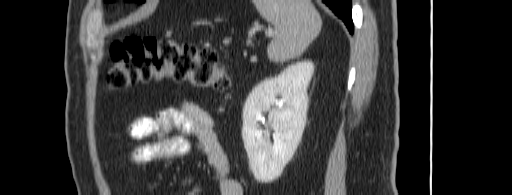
Sagittal reformat of a contrast-enhanced CT, soft-tissue window.
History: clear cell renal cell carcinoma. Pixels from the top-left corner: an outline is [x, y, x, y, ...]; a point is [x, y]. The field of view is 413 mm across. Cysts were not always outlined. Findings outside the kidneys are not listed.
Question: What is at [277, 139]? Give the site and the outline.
Answer: Left kidney, 108 × 54 mm; outline [299, 59, 310, 59, 314, 69, 307, 90, 307, 122, 301, 141, 278, 178, 271, 182, 259, 182, 249, 169, 241, 134, 242, 109, 246, 96, 263, 78, 272, 77].